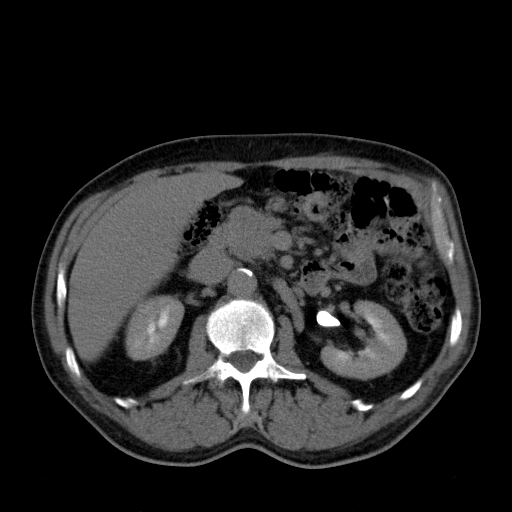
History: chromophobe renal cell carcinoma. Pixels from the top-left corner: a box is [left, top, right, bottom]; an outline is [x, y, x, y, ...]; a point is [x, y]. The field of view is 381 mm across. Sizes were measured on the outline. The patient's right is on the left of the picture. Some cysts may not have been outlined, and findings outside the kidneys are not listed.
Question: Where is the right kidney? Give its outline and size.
Answer: Outline [175, 295, 183, 305, 183, 315, 166, 351, 154, 359, 133, 360, 127, 356, 125, 346, 125, 331, 131, 313, 138, 302, 149, 296], 58 × 37 mm, mean 90 HU.
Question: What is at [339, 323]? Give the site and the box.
Answer: Left kidney (part 1 of 2); box [334, 320, 341, 328].
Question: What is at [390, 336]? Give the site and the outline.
Answer: Left kidney (part 2 of 2), 66 × 60 mm, averaging 85 HU; outline [358, 300, 373, 301, 388, 309, 396, 319, 406, 342, 404, 356, 396, 368, 366, 380, 341, 376, 328, 369, 320, 358, 320, 351, 327, 340, 347, 345, 354, 351, 362, 347, 354, 334, 355, 320, 345, 312, 349, 308, 352, 309].
Axial slice of a contrast-enhanced CT (delayed phase), soft-tissue window (W 400, L 90).